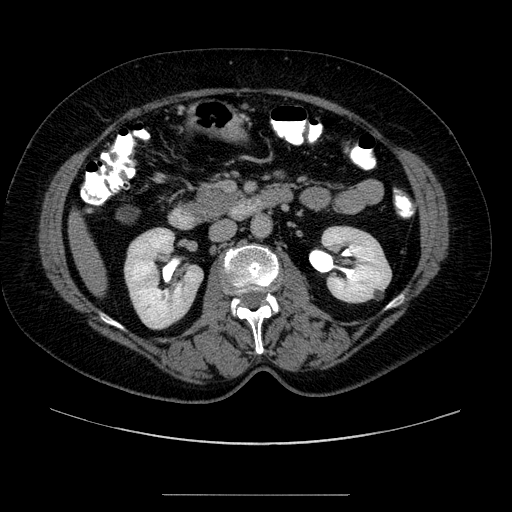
Picture 1: Contrast-enhanced CT (delayed phase), axial slice, soft-tissue window (W 400, L 90).
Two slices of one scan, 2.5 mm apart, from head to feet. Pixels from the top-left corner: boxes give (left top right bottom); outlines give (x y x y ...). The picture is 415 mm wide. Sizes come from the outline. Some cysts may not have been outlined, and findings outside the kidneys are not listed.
The picture shows the right kidney (part 1 of 2), 83 × 66 mm; outline (154 228 174 231 176 253 201 267 204 275 185 315 168 328 160 329 148 328 136 313 123 270 130 242 143 232). Right kidney (part 2 of 2): 5 mm in long axis; box (177 242 182 246). Left kidney: 70 × 57 mm; outline (332 226 348 226 365 231 379 242 391 271 390 282 384 291 375 289 373 299 361 303 341 301 329 292 326 275 321 271 319 248 324 230). A cyst in the middle part of the left kidney is seen (10 × 9 mm); box (373 289 383 300).
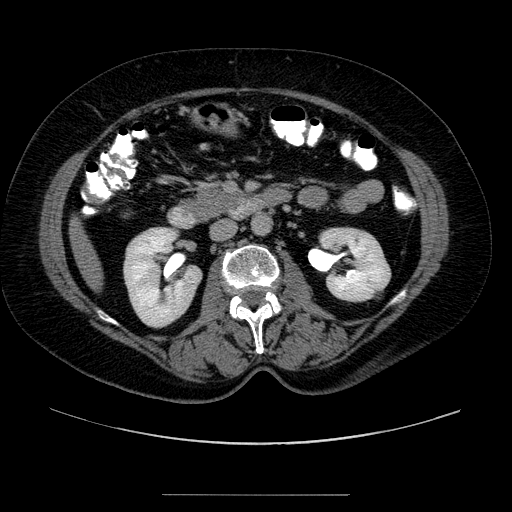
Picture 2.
Right kidney: 84 × 66 mm; outline (154 227 171 227 179 230 179 239 184 244 184 247 175 251 185 252 187 256 187 263 200 267 202 278 185 313 166 326 155 328 143 323 131 306 122 271 124 255 131 239 143 230). Edge of the right renal cyst: 12 × 9 mm; outline (162 291 166 292 167 301 166 303 157 303 159 293). The picture shows the left kidney, 70 × 57 mm; outline (329 227 349 227 372 234 390 268 390 280 383 290 375 291 372 298 360 302 342 300 333 296 326 285 327 274 321 270 322 256 317 246 320 230). Cyst in the middle part of the left kidney: 9 mm in long axis; box (373 291 382 299).